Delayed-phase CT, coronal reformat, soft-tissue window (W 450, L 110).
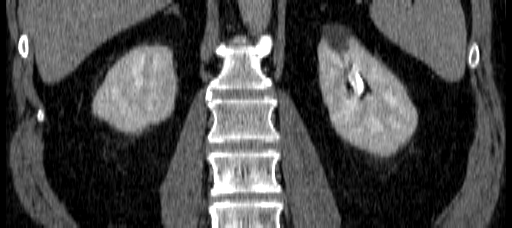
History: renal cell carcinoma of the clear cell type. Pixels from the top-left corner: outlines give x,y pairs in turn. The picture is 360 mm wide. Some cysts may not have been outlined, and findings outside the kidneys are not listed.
Right kidney: 7.3 × 5.5 cm, mean 165 HU; outline (141,43,161,43,168,46,173,53,177,79,174,108,170,116,140,134,125,134,94,116,94,93,118,57). Left renal cyst: 2.5 cm in long axis, mean 10 HU; outline (324,25,342,25,344,28,349,29,353,36,350,40,349,49,341,56,339,56,330,49,322,37,322,30). The picture shows the left kidney, 9.7 cm in long axis, about 165 HU; outline (354,37,373,56,383,61,405,86,416,110,417,124,409,141,394,155,373,156,343,141,333,127,323,102,319,83,317,51,320,40,324,40,330,49,340,57,347,52).